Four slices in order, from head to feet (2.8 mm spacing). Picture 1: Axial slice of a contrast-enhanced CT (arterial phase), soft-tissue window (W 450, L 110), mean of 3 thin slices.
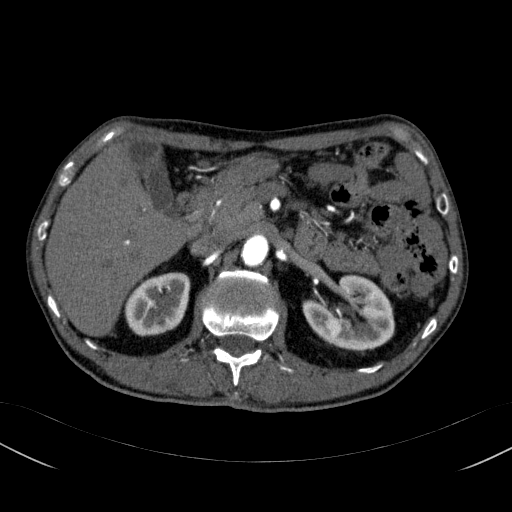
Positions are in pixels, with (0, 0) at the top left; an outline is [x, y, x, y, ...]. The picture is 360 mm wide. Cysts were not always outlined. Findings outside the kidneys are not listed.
- Right kidney: 55 × 39 mm; outline [172, 272, 186, 274, 190, 284, 188, 301, 178, 325, 155, 335, 133, 333, 125, 313, 132, 291, 151, 277]
- Left kidney: 68 × 52 mm; outline [342, 276, 364, 277, 385, 294, 393, 311, 394, 333, 382, 345, 372, 349, 341, 348, 326, 342, 311, 329, 303, 313, 303, 302, 321, 298, 329, 302, 330, 305, 340, 303, 347, 304, 347, 301, 333, 292, 332, 287, 337, 284]
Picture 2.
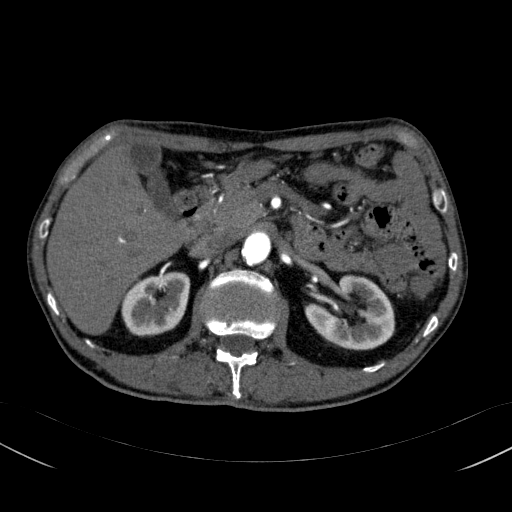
- Right kidney: 57 mm in long axis; outline [168, 272, 187, 274, 190, 284, 188, 300, 176, 326, 153, 335, 137, 335, 129, 332, 122, 314, 127, 291, 149, 276]
- Left kidney: 66 mm in long axis; outline [346, 275, 365, 277, 379, 286, 393, 308, 394, 332, 387, 341, 374, 348, 343, 348, 317, 333, 305, 315, 305, 305, 318, 303, 325, 295, 364, 308, 364, 304, 359, 302, 356, 294, 351, 294, 351, 299, 347, 300, 332, 288]
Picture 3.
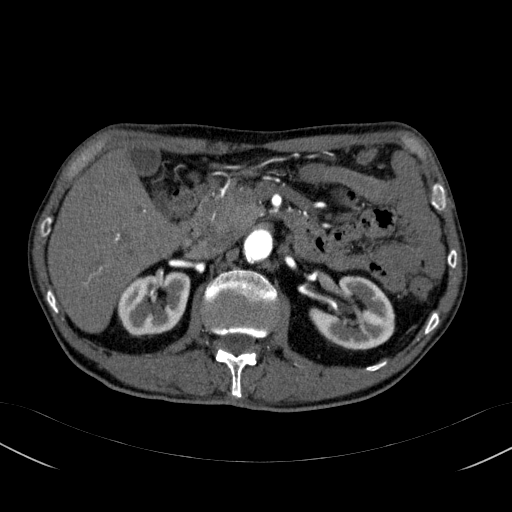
- Right kidney: 58 × 43 mm; outline [171, 272, 188, 275, 190, 286, 186, 306, 171, 330, 156, 334, 134, 335, 125, 330, 118, 317, 117, 306, 120, 295, 133, 280]
- Left kidney: 62 × 52 mm; outline [343, 276, 358, 276, 370, 280, 384, 293, 393, 308, 394, 331, 380, 345, 366, 349, 344, 348, 325, 338, 312, 321, 309, 313, 310, 308, 328, 310, 323, 301, 326, 295, 346, 302, 331, 292]
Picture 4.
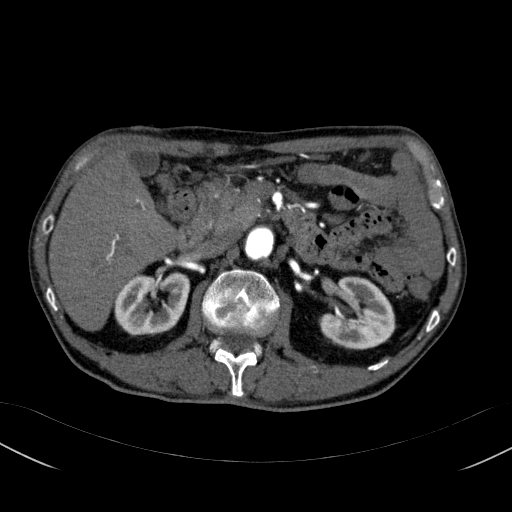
- Right kidney: 59 mm in long axis; outline [173, 272, 187, 275, 189, 280, 187, 301, 178, 321, 170, 330, 155, 334, 133, 335, 118, 324, 115, 302, 118, 293, 129, 279, 140, 275, 160, 274, 164, 276]
- Left kidney: 55 × 51 mm; outline [356, 276, 369, 280, 381, 289, 393, 309, 394, 331, 379, 345, 365, 349, 346, 348, 322, 333, 318, 319, 324, 312, 333, 311, 325, 301, 326, 296, 342, 277]